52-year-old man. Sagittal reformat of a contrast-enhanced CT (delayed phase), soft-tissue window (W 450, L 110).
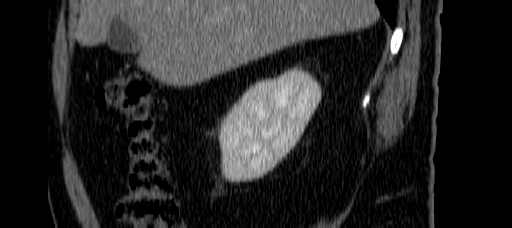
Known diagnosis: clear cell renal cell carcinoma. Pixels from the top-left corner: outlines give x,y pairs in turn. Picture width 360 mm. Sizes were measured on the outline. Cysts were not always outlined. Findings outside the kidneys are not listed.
FINDINGS: Right kidney: 96 mm in long axis; outline (290,68,301,68,309,72,319,83,321,98,297,145,262,177,252,181,226,180,222,175,218,129,232,104,237,102,248,86,260,79,273,78).